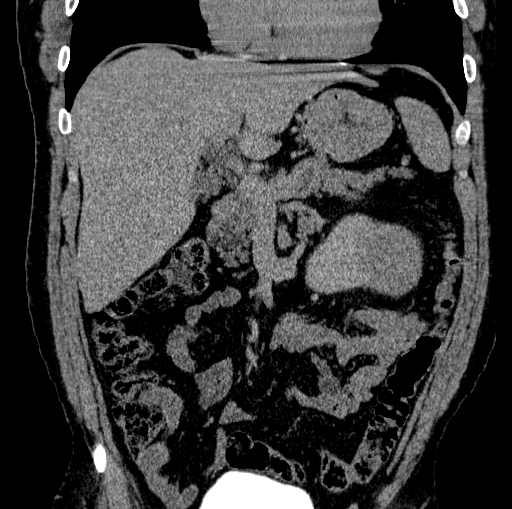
TECHNIQUE: Coronal reformat of a contrast-enhanced CT (delayed phase), soft-tissue window (W 300, L 70).
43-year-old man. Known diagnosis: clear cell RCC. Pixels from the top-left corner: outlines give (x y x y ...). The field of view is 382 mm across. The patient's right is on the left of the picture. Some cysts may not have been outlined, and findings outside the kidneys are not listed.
FINDINGS:
1. Left kidney: outline (348 215 361 215 364 218 354 230 349 255 355 272 356 287 327 294 314 292 305 278 310 255 341 219).
2. The outer part of the left renal mass is seen (6.5 × 5.6 cm); outline (362 219 398 224 419 239 422 251 421 274 416 284 404 294 395 297 357 286 350 252 355 230).